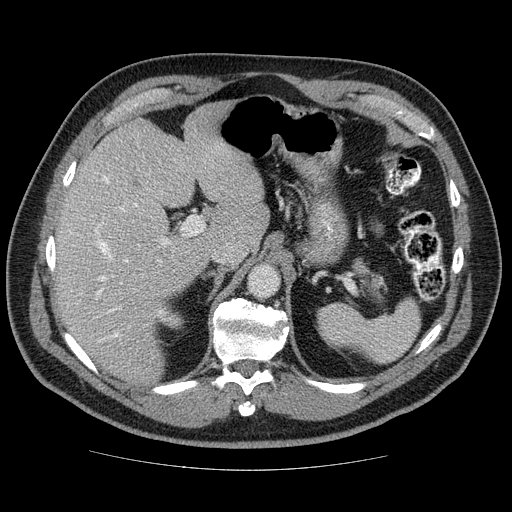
Picture 1: Contrast-enhanced CT (venous phase), axial slice, soft-tissue window (W 400, L 50).
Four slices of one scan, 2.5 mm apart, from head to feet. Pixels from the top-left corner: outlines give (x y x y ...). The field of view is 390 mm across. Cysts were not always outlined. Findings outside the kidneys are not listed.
FINDINGS: The picture shows the right kidney, 2.1 × 1.2 cm; outline (159 309 162 309 168 314 179 314 183 321 180 327 172 328 162 321 159 314).
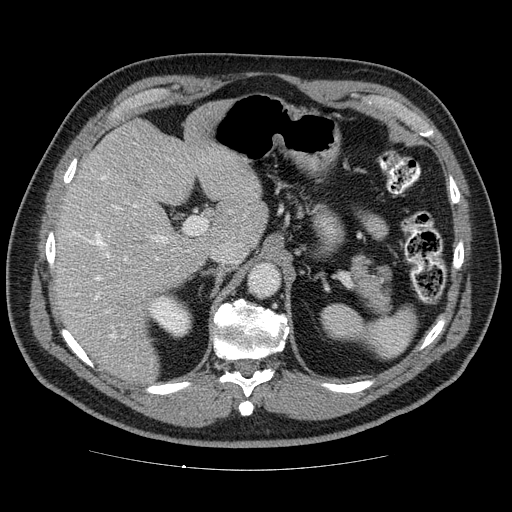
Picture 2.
FINDINGS: The right kidney is seen (3.8 cm in long axis); outline (160 295 175 297 184 302 192 317 191 329 188 334 175 338 160 328 152 318 149 309 153 298).
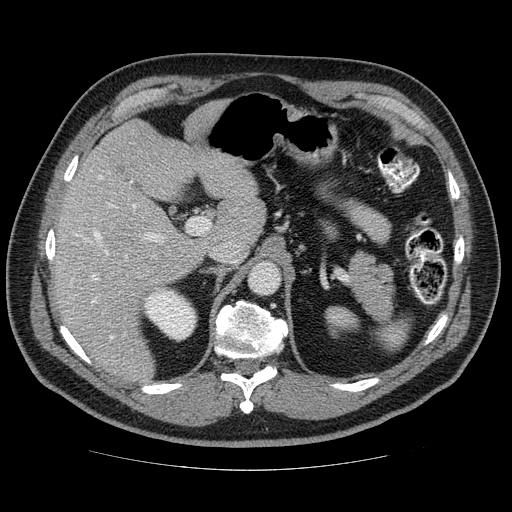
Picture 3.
FINDINGS: The picture shows the right kidney, 4.5 × 3.3 cm; outline (171 288 191 301 196 311 197 321 189 337 180 341 170 339 148 319 144 303 149 293).
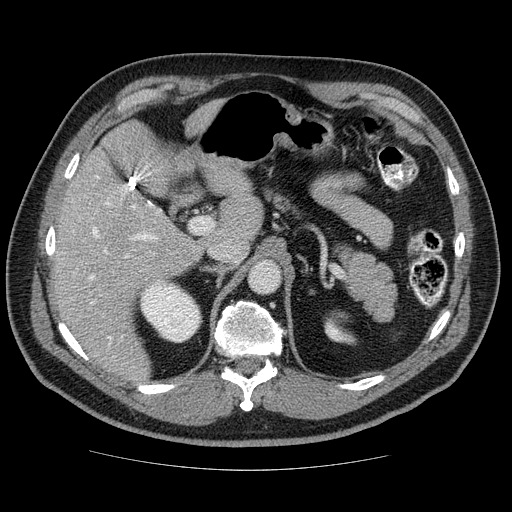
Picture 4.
FINDINGS:
1. The picture shows the right kidney, 5.2 × 3.9 cm; outline (155 283 172 283 185 289 200 310 201 322 196 333 178 343 160 337 141 311 140 299 144 288).
2. The picture shows the left kidney, outline (328 320 341 329 350 333 355 340 354 343 350 344 332 340 325 332 325 322).